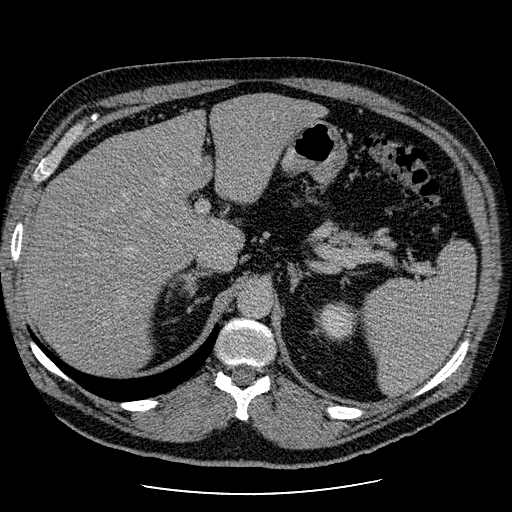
Picture 1: Delayed-phase CT, axial slice, soft-tissue window (W 360, L 60).
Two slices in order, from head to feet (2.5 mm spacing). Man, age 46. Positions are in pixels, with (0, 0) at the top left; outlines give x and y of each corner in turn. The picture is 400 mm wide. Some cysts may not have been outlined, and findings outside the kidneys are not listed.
FINDINGS: The picture shows the left kidney, 33 × 30 mm, mean 90 HU; <outline>344 301 352 306 356 316 356 322 353 333 348 339 340 341 333 340 323 333 317 319 319 310 326 303</outline>.
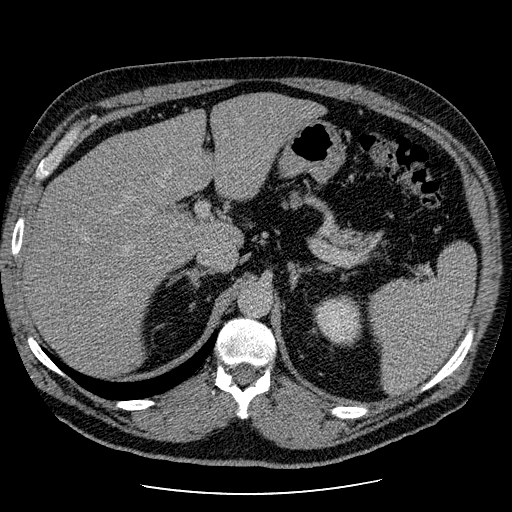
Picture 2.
FINDINGS: The picture shows the left kidney, 43 mm in long axis, mean 105 HU; <outline>345 295 359 305 361 331 359 338 351 346 334 344 320 331 314 319 314 309 321 300</outline>.